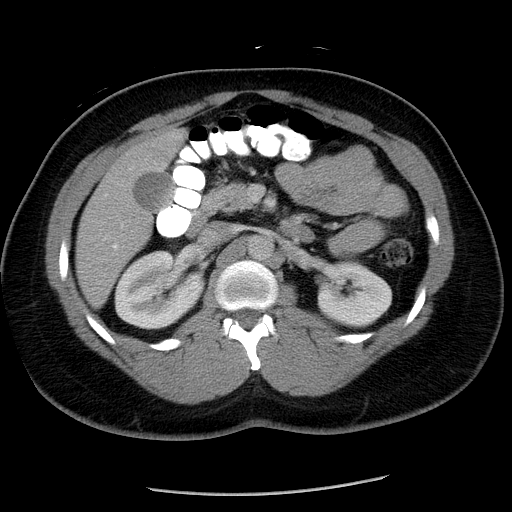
Picture 1: Axial slice of a venous-phase CT, soft-tissue window (W 360, L 60).
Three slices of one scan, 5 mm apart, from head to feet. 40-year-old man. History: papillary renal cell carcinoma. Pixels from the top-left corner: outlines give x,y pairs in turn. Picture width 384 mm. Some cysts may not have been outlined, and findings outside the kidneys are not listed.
[{"finding": "right kidney", "details": "7.1 cm in long axis", "outline": "(159,250,167,251,187,266,187,272,194,271,202,274,204,285,199,299,188,312,165,327,147,329,123,321,115,308,115,291,122,273,142,256)"}, {"finding": "left kidney", "details": "5.7 cm in long axis", "outline": "(356,262,382,278,391,290,388,309,372,323,360,327,341,324,323,315,318,307,319,283,328,264)"}]
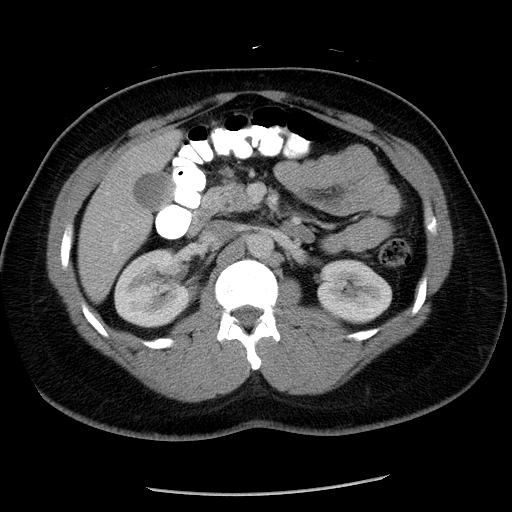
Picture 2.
[{"finding": "right kidney", "details": "6.3 × 5.5 cm", "outline": "(156,249,168,249,175,253,186,270,183,281,191,279,195,285,192,300,173,321,160,326,145,327,127,321,118,315,114,303,115,287,120,275,137,257)"}, {"finding": "left kidney", "details": "5.8 cm in long axis", "outline": "(349,259,369,266,386,280,391,289,391,299,387,308,371,320,356,323,322,308,317,290,321,269,325,264)"}]
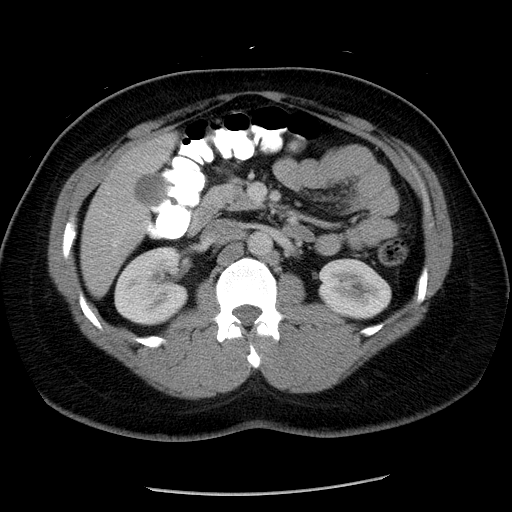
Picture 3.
[{"finding": "right kidney", "details": "6.5 × 5.2 cm, averaging 125 HU", "outline": "(158,247,172,247,178,251,184,270,184,275,178,282,187,292,184,305,166,321,152,325,133,322,120,315,114,303,114,293,117,280,125,267,144,252)"}, {"finding": "left kidney", "details": "5.8 × 4.3 cm, about 120 HU", "outline": "(346,258,366,263,390,288,391,296,387,306,372,317,361,319,333,311,322,301,318,291,321,283,319,273,323,265)"}]